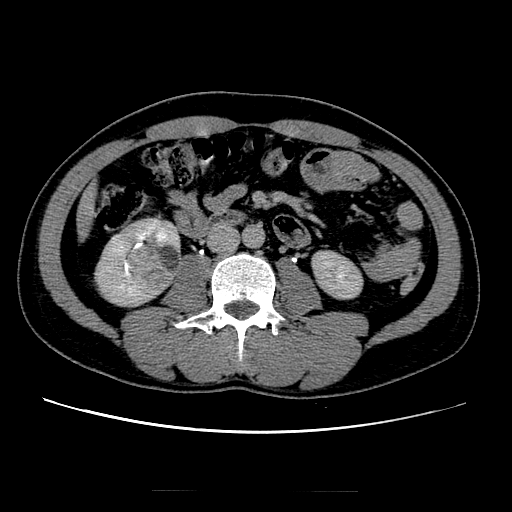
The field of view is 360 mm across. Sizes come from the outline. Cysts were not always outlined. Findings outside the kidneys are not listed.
The right kidney is seen. The picture shows a mass in the lower pole of the right kidney, 3.7 × 3.5 cm. The left kidney is seen (4.3 × 2.9 cm).
Tissue diagnosis of the mass in the lower pole of the right kidney: clear cell RCC.
Delayed-phase CT, axial slice, soft-tissue window (W 300, L 70).